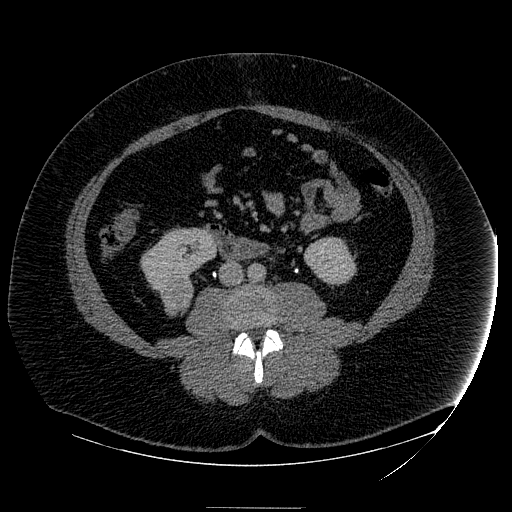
Picture 1: Contrast-enhanced CT, axial slice, soft-tissue window (W 400, L 90).
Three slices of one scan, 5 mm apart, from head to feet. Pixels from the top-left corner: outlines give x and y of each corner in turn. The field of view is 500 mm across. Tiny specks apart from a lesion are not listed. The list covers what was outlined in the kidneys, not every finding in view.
The picture shows a tumor in the right kidney, 45 × 34 mm; <outline>167 274 184 274 191 281 193 296 186 312 180 311 176 316 169 317 164 311 160 296 161 282</outline>. The picture shows the right kidney, <outline>179 227 199 227 209 231 216 244 216 254 189 276 177 272 166 274 160 282 159 294 148 286 140 266 141 255 157 242 164 232</outline>. The left kidney is seen (56 mm in long axis); <outline>331 236 342 238 345 241 354 258 356 268 355 275 348 283 338 285 329 285 323 282 313 273 303 259 303 254 307 246 322 237</outline>.
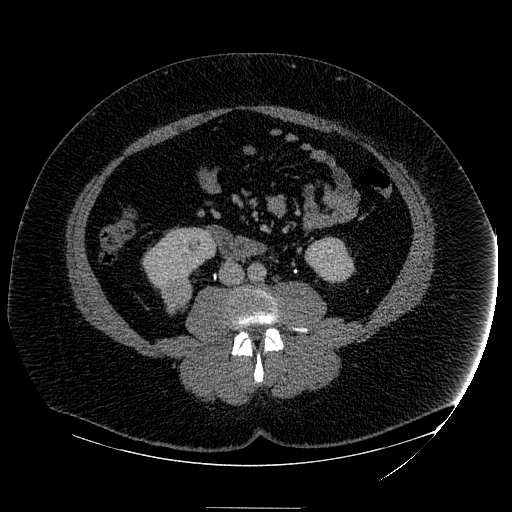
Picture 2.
A tumor in the right kidney is seen (41 × 31 mm); <outline>175 275 181 275 187 277 192 287 192 291 186 309 183 310 180 310 171 315 166 311 164 300 161 296 161 287 164 279</outline>. Right kidney: <outline>175 227 200 227 209 231 216 244 212 258 189 276 175 274 167 277 160 292 151 285 141 262 148 247</outline>. The left kidney is seen (53 × 43 mm); <outline>328 236 341 240 352 257 355 271 345 281 330 283 317 276 304 257 307 247 313 241</outline>.
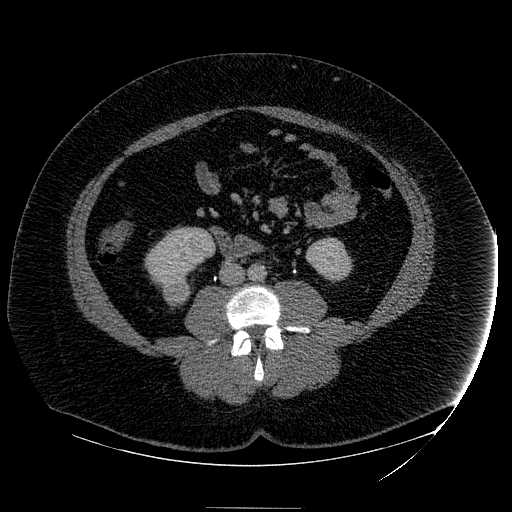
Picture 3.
The picture shows the edge of the tumor in the right kidney, 34 × 29 mm; <outline>171 277 183 277 186 280 190 287 190 294 187 300 180 306 175 307 173 309 171 309 162 295 163 284</outline>. The right kidney is seen (75 mm in long axis); <outline>175 227 199 227 208 231 213 238 215 251 213 256 188 274 187 281 183 276 171 276 163 284 161 289 151 282 144 267 145 254 167 231</outline>. Left kidney: 50 mm in long axis; <outline>324 237 336 237 342 242 352 259 351 272 345 279 335 282 325 279 317 273 305 257 307 247 313 242</outline>.
Tissue diagnosis of the tumor in the right kidney: clear cell renal cell carcinoma.